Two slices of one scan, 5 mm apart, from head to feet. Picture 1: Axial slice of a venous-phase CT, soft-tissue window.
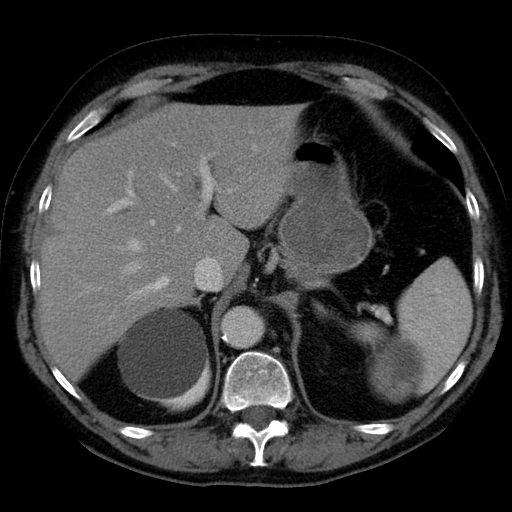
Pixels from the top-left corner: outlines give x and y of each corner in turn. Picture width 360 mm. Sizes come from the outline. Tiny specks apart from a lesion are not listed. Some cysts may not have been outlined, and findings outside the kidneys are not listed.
FINDINGS:
1. A right renal cyst is seen (68 mm in long axis); <outline>177 309 192 317 202 330 207 352 203 370 196 383 181 395 161 399 140 396 134 393 123 379 118 365 119 342 133 323 150 312</outline>.
2. The picture shows the right kidney, <outline>208 357 211 373 209 388 202 400 189 409 171 412 158 403 141 397 161 400 185 393 198 380</outline>.
3. The picture shows the edge of the tumor in the left kidney, 48 × 40 mm; <outline>388 336 412 342 422 358 422 377 414 395 401 402 392 402 375 395 368 380 368 360 375 343</outline>.
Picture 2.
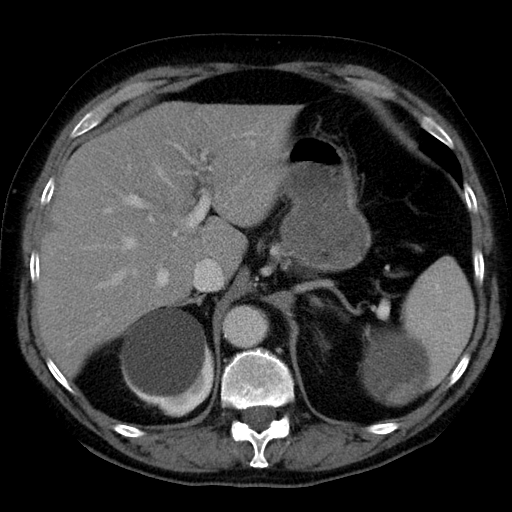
FINDINGS:
1. Right renal cyst: 65 × 59 mm; <outline>162 308 174 308 186 312 201 326 205 338 204 361 201 372 188 389 175 396 157 396 144 393 129 383 120 365 119 353 128 327 149 312</outline>.
2. Right kidney: <outline>206 344 211 353 213 376 209 394 185 415 164 414 157 406 147 404 136 396 124 381 122 369 129 383 144 394 175 397 188 389 201 372</outline>.
3. The picture shows a tumor in the left kidney, 56 mm in long axis; <outline>381 328 400 328 417 339 425 349 429 362 429 379 426 390 413 400 398 405 386 404 368 394 359 371 371 334</outline>.
IMPRESSION: The tumor in the left kidney proved to be papillary renal cell carcinoma.